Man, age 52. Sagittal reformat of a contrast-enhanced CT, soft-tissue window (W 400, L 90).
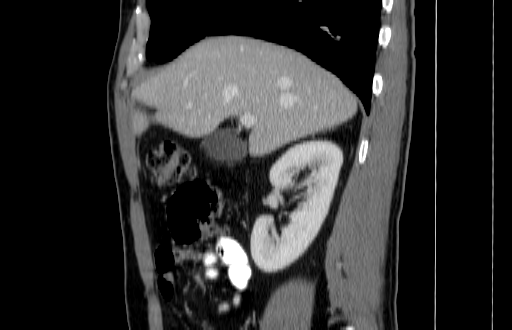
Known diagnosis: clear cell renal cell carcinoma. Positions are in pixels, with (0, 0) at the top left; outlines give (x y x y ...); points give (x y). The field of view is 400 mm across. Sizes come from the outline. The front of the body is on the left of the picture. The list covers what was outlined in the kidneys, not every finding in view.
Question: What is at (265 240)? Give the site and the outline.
Answer: Right kidney, 11.6 × 5.4 cm; outline (320 138 323 141 332 141 341 148 343 162 319 232 302 255 280 271 262 271 257 267 251 254 251 234 255 219 259 215 273 215 275 229 279 233 288 219 285 214 279 216 278 214 283 211 293 210 297 205 296 202 291 201 284 207 275 210 270 197 273 187 269 177 271 167 284 151 301 141 316 141).